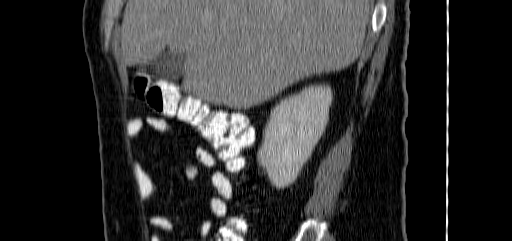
TECHNIQUE: Sagittal reformat of a delayed-phase CT, soft-tissue window (W 450, L 110).
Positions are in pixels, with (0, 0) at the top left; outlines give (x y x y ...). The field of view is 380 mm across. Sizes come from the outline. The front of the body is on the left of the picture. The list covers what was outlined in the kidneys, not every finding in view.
FINDINGS: The right kidney is seen (8.6 × 4.2 cm, about 160 HU); outline (324 83 332 92 324 131 294 182 285 187 276 187 271 183 257 158 271 110 280 99 298 93 307 85).